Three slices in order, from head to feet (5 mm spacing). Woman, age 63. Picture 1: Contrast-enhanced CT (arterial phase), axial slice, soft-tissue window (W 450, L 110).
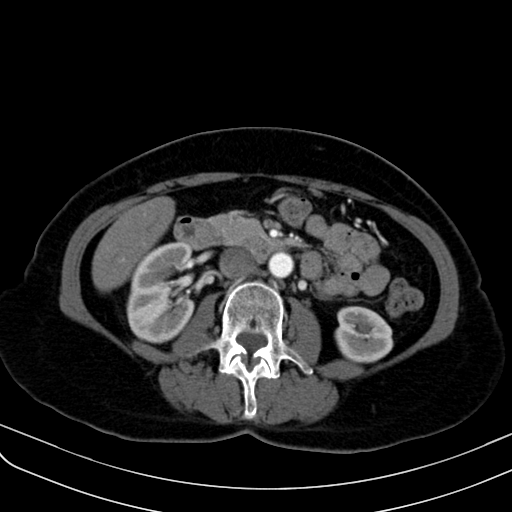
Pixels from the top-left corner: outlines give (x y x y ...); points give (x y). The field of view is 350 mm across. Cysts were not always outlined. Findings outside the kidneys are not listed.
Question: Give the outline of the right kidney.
Answer: Outline (170 242 184 242 190 247 194 263 190 271 193 275 193 290 190 295 194 305 193 312 176 336 160 342 140 339 129 326 126 313 133 273 138 263 150 251), 7.3 cm in long axis.
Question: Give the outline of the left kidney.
Answer: Outline (360 306 380 314 392 329 391 351 371 362 354 361 343 357 335 338 337 315 340 308), 4.5 × 3.8 cm.
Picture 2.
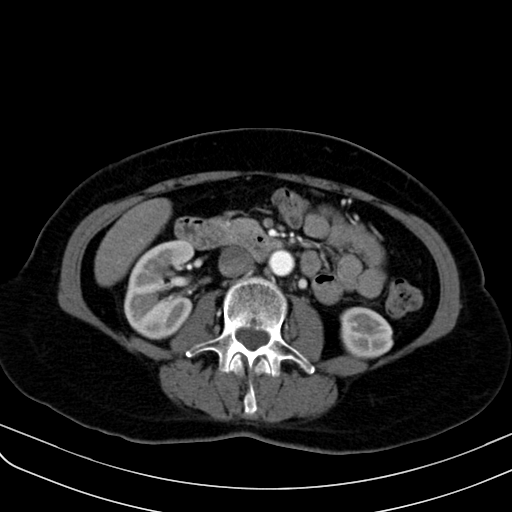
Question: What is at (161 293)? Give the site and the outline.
Answer: Right kidney, 7.2 × 4.9 cm; outline (187 241 193 248 193 268 177 273 191 275 190 313 180 328 169 336 153 339 139 334 128 324 124 312 128 280 135 263 146 250 162 242).
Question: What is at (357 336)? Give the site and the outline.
Answer: Left kidney, 4.2 × 3.4 cm, averaging 140 HU; outline (351 307 365 307 381 314 392 328 391 348 373 358 353 356 344 348 341 340 341 314).
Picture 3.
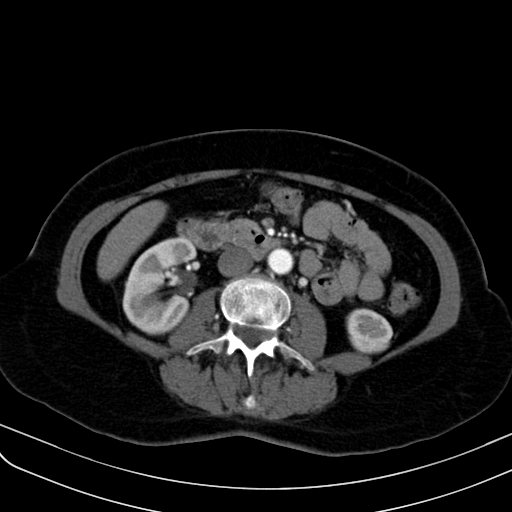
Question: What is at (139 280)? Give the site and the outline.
Answer: Right kidney, 7.1 × 4.7 cm; outline (178 237 188 239 195 250 188 297 188 311 170 331 157 335 147 334 129 322 123 309 128 274 140 253 158 242).
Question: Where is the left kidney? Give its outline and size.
Answer: Outline (355 308 369 308 388 320 393 333 387 349 379 352 366 353 352 348 346 327 346 317 351 310), 3.6 cm in long axis, averaging 145 HU.